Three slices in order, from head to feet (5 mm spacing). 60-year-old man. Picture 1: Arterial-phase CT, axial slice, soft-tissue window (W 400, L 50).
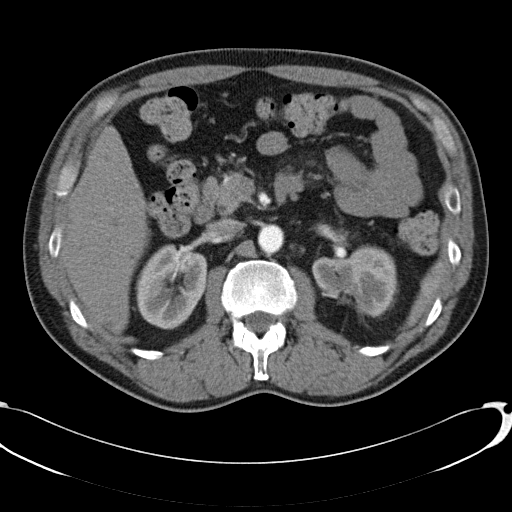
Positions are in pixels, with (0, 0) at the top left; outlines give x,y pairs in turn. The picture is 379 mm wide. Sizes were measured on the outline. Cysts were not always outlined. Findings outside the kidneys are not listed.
- Right kidney: 65 × 49 mm; outline (168,244,176,248,186,246,202,254,206,259,205,288,186,319,172,328,162,328,149,323,142,316,137,303,137,281,142,267,159,248)
- Left kidney: 66 × 48 mm, averaging 65 HU; outline (364,245,384,250,392,256,395,266,396,290,391,304,382,314,372,316,358,312,354,298,340,293,334,298,324,296,312,273,313,261,320,257,330,257,344,252,349,255)
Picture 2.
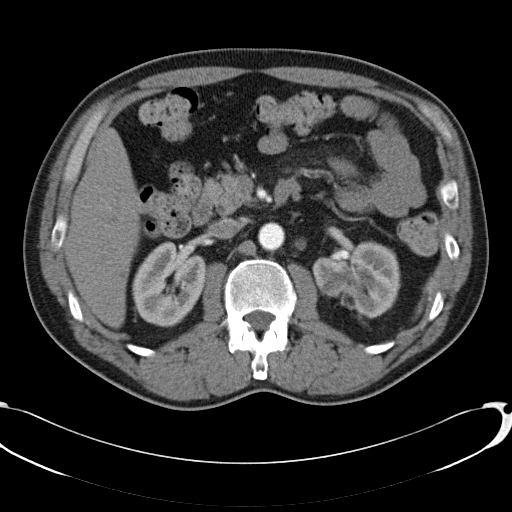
- Right kidney: 64 × 50 mm, mean 85 HU; outline (164,242,189,248,201,255,205,263,204,283,197,301,181,321,169,326,144,320,136,307,133,294,134,279,140,264)
- Left kidney: 67 × 53 mm, averaging 70 HU; outline (362,242,380,244,393,251,397,261,399,286,392,306,374,317,363,315,354,308,352,298,324,294,329,289,326,283,319,290,312,269,314,261)
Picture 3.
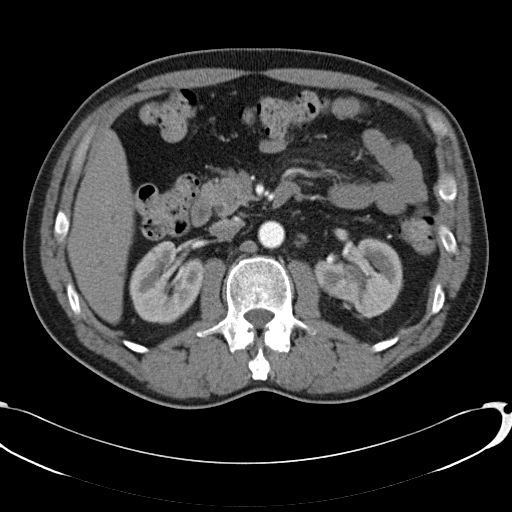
- Right kidney: 62 × 51 mm, about 85 HU; outline (170,241,188,249,185,259,201,260,203,266,201,286,193,303,176,320,166,323,148,321,135,309,130,292,131,278,137,264,153,246)
- Left kidney: 66 mm in long axis; outline (366,238,382,241,395,250,400,261,401,286,389,309,371,317,362,315,348,302,323,291,314,271,316,262,331,253,347,262,340,254,343,247,352,243,357,244)